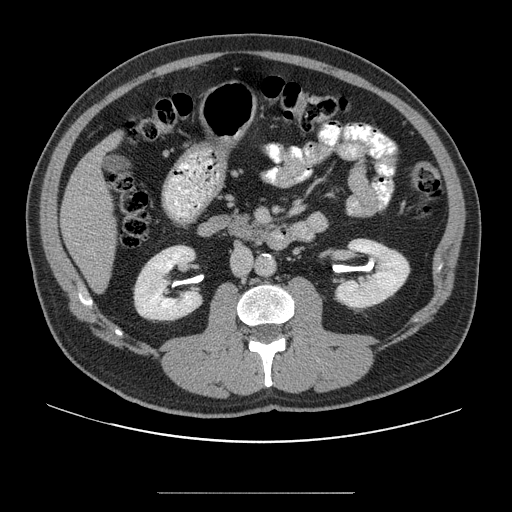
Picture 1: Contrast-enhanced CT, axial slice, soft-tissue window (W 400, L 40).
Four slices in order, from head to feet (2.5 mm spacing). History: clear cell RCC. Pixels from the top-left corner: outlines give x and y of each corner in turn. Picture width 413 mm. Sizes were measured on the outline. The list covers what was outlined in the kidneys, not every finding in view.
[{"finding": "right kidney", "details": "69 × 56 mm, averaging 165 HU", "outline": "<outline>185 245 191 247 195 254 193 261 197 265 197 269 180 271 174 268 170 274 173 279 198 275 198 285 202 298 201 305 188 314 170 321 151 320 141 316 134 305 133 289 143 265 154 255 169 246</outline>"}, {"finding": "left kidney", "details": "66 × 55 mm, mean 170 HU", "outline": "<outline>351 240 373 240 403 254 408 262 409 272 403 285 391 297 362 309 350 308 335 299 338 284 334 281 335 278 356 278 365 274 362 271 337 273 343 263 362 265 367 259 365 255 343 259</outline>"}]
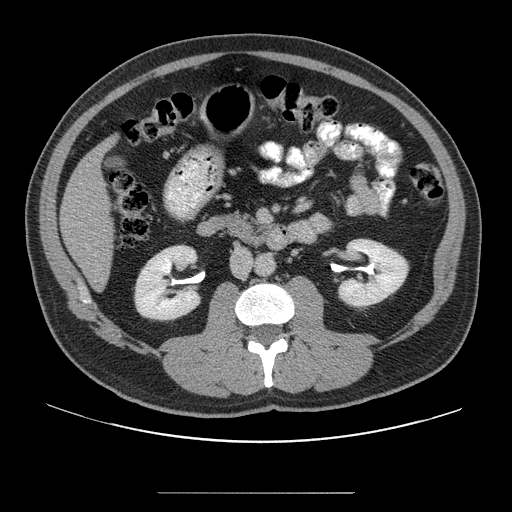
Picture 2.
[{"finding": "right kidney", "details": "69 mm in long axis", "outline": "<outline>173 245 190 246 197 256 197 267 188 267 179 271 173 267 171 272 177 278 198 273 199 304 189 313 172 320 153 320 140 315 134 302 134 290 140 270 148 259 166 247</outline>"}, {"finding": "left kidney", "details": "64 mm in long axis, mean 160 HU", "outline": "<outline>359 238 376 241 398 252 407 261 408 270 403 284 389 297 375 304 357 308 338 298 339 283 336 280 342 276 345 279 354 278 357 272 338 273 340 265 360 266 366 262 368 258 365 255 361 260 342 258 348 242</outline>"}]
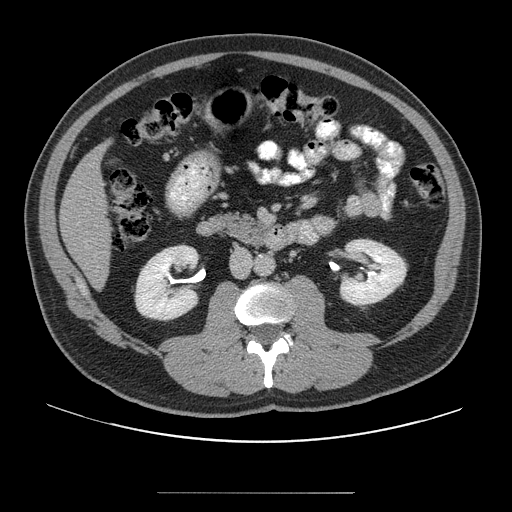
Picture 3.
[{"finding": "right kidney", "details": "69 mm in long axis, mean 165 HU", "outline": "<outline>188 245 195 248 199 258 198 267 193 272 198 271 199 281 194 290 198 298 197 303 189 311 169 320 158 320 141 315 134 297 141 268 166 247</outline>"}, {"finding": "left kidney", "details": "60 × 54 mm", "outline": "<outline>355 239 369 239 390 246 403 257 407 267 403 283 389 296 377 302 358 306 340 297 338 266 351 276 362 264 341 258 344 247</outline>"}]
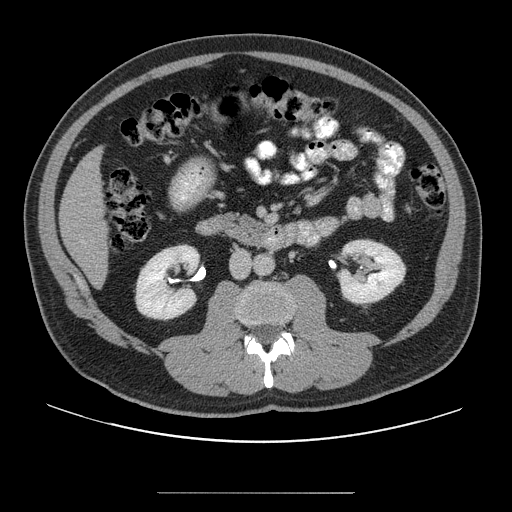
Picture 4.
[{"finding": "right kidney", "details": "69 × 52 mm, about 155 HU", "outline": "<outline>189 245 195 247 199 254 198 281 190 283 196 298 191 309 166 320 142 314 135 300 140 268 156 253 167 247</outline>"}, {"finding": "left kidney", "details": "58 × 53 mm", "outline": "<outline>359 239 388 245 399 255 405 267 401 284 388 296 368 304 355 304 342 297 336 276 342 265 338 258 341 248</outline>"}]